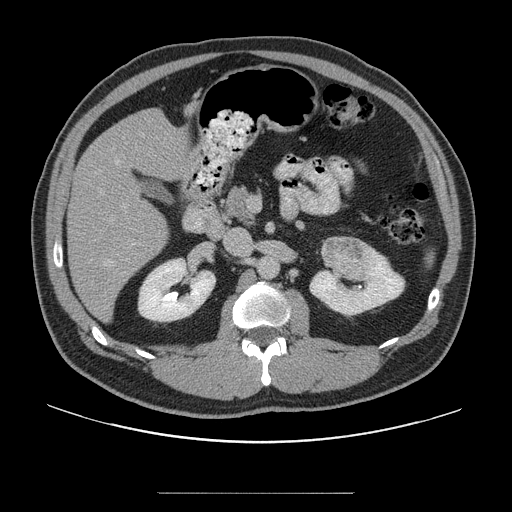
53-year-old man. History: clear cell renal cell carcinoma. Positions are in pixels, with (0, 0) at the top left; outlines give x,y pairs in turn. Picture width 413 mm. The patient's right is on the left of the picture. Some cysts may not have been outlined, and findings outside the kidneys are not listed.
- Right kidney: 69 mm in long axis, mean 155 HU; outline (183,258,196,263,198,270,214,273,216,283,210,295,191,315,161,323,140,315,140,286,154,267,166,260)
- Tumor in the left kidney: 44 mm in long axis, mean 90 HU; outline (346,236,357,238,369,245,372,251,372,258,369,271,364,276,356,280,349,280,336,275,325,266,321,253,323,241,329,237)
- Left kidney: about 140 HU; outline (371,246,388,258,392,269,399,272,404,281,403,291,399,297,372,310,350,316,327,308,312,295,309,287,315,273,325,267,343,277,340,281,346,285,361,283,351,281,362,278,370,270,373,258)
Axial slice of a contrast-enhanced CT, soft-tissue window (W 400, L 40).